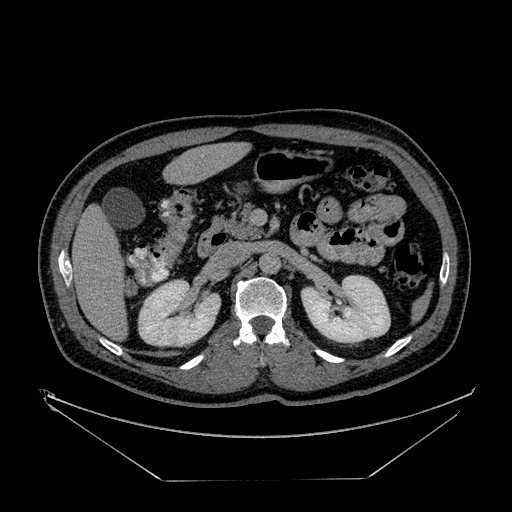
Picture 1: Axial slice of a contrast-enhanced CT, soft-tissue window (W 400, L 90).
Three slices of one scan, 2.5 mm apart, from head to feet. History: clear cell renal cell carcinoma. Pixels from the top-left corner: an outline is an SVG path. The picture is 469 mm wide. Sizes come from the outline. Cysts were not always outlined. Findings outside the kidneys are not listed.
[{"finding": "right kidney", "details": "82 × 62 mm", "outline": "M181 278L190 284L199 283L202 289L218 293L221 302L214 324L205 335L190 345H152L143 341L139 335V311L143 300L156 287Z"}, {"finding": "left kidney", "details": "89 × 66 mm", "outline": "M359 274L371 278L381 288L390 313V326L381 336L359 342L344 343L328 339L310 322L302 304L301 289L315 284H340L346 276Z"}]
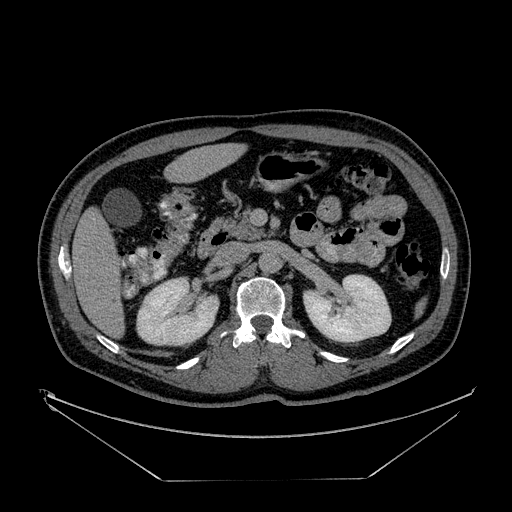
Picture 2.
[{"finding": "right kidney", "details": "82 × 62 mm", "outline": "M187 277L189 282L195 281L201 284L202 289L218 295L219 307L213 326L190 344L153 345L138 335L136 320L144 296L153 287L171 278Z"}, {"finding": "left kidney", "details": "87 mm in long axis", "outline": "M349 274H362L372 278L381 287L390 309L391 320L386 332L360 341L340 342L328 339L314 327L303 304L304 289L332 282L340 284L342 278Z"}]
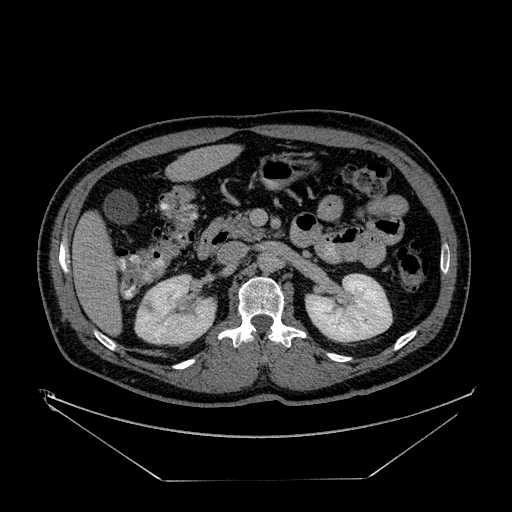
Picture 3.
[{"finding": "outer part of the region outlined for the tumor in the middle part of the right kidney", "outline": "M148 300L152 301L155 309L150 313L143 309L141 304Z"}, {"finding": "right kidney", "details": "81 mm in long axis", "outline": "M190 274L201 285L202 293L214 296L216 309L212 324L191 342L156 345L143 341L134 331L138 306L143 295L167 278Z"}, {"finding": "left kidney", "details": "85 mm in long axis", "outline": "M347 274L368 275L385 292L392 313V323L384 332L368 339L341 342L329 339L312 323L305 308V293L333 282L340 285Z"}]